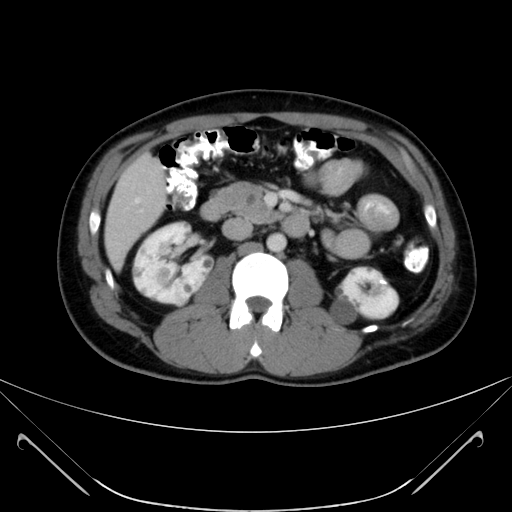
Picture 1: Venous-phase CT, axial slice, soft-tissue window (W 360, L 60).
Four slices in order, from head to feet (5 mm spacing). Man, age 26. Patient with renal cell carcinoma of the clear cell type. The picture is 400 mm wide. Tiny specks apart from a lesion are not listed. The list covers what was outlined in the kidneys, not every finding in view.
Right kidney: 68 × 58 mm. Left renal cyst (no. 1): 5 mm in long axis. The picture shows a left renal cyst (no. 2), 24 × 22 mm, mean 20 HU. The left kidney is seen (50 × 39 mm). The picture shows a left renal cyst (no. 3), 4 mm in long axis.
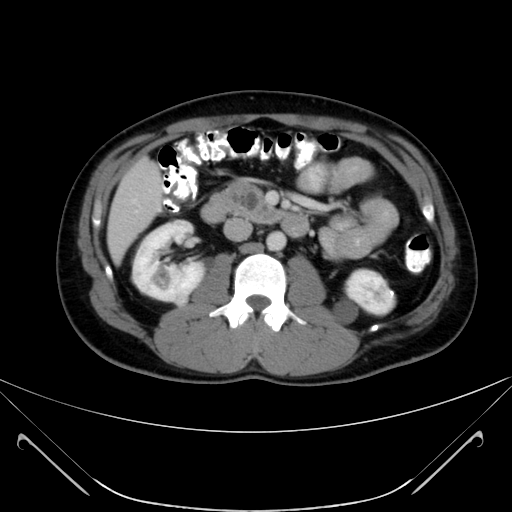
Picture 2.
The right kidney is seen (68 × 58 mm). The picture shows a left renal cyst (no. 2), 22 × 20 mm, about 20 HU. The picture shows the left kidney, 44 mm in long axis, about 160 HU.
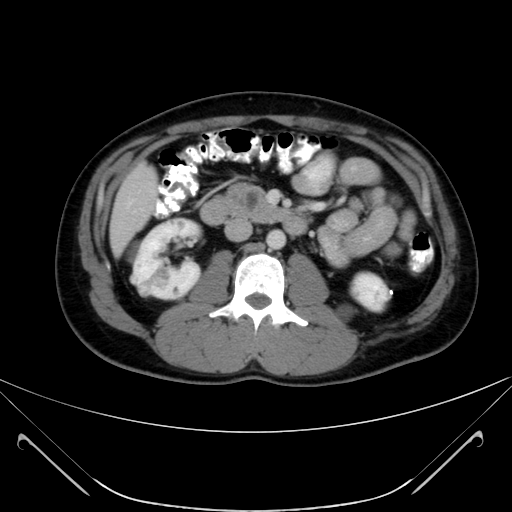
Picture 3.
The picture shows the edge of the right renal cyst, 18 mm in long axis. The right kidney is seen (72 × 55 mm). The picture shows a left renal cyst (no. 2), 17 × 15 mm, about 5 HU. The left kidney is seen (37 mm in long axis).
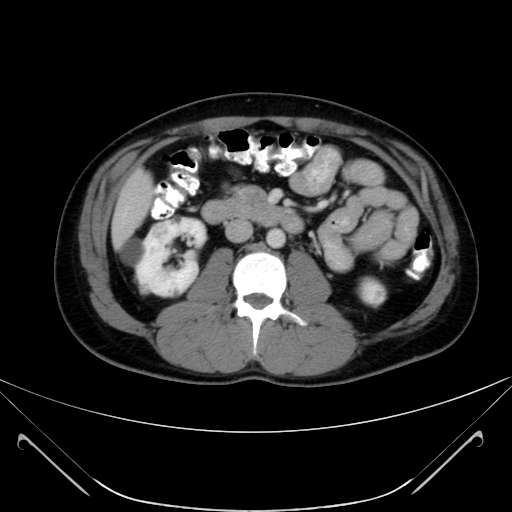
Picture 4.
A right renal cyst is seen (23 × 20 mm, mean 15 HU). Right kidney: 73 × 53 mm. Left kidney: 27 × 22 mm.